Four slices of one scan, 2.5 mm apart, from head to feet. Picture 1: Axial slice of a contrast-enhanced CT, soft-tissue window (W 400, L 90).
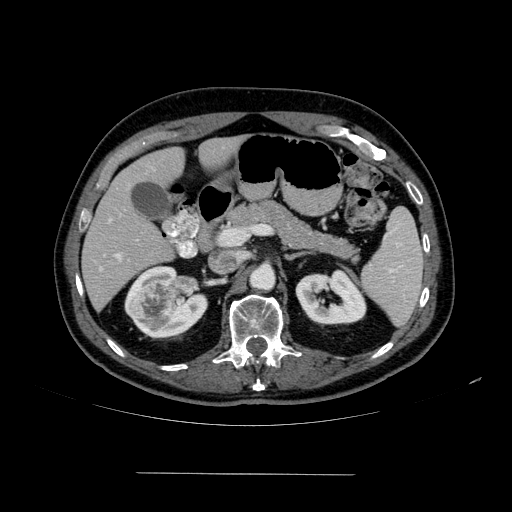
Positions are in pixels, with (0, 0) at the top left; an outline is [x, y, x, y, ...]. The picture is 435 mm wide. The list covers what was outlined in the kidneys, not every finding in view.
The picture shows a right renal mass, 47 × 38 mm, mean 125 HU; outline [154, 279, 169, 280, 176, 283, 178, 287, 176, 311, 168, 320, 154, 321, 139, 319, 132, 316, 129, 312, 128, 306, 130, 301, 148, 281]. The right kidney is seen; outline [167, 266, 194, 282, 198, 291, 207, 298, 207, 308, 199, 320, 184, 332, 155, 338, 143, 334, 125, 312, 125, 298, 132, 283, 150, 268]. Left kidney: 63 × 48 mm; outline [337, 270, 342, 271, 364, 299, 364, 315, 347, 323, 328, 324, 312, 320, 298, 300, 296, 288, 306, 275, 329, 276].
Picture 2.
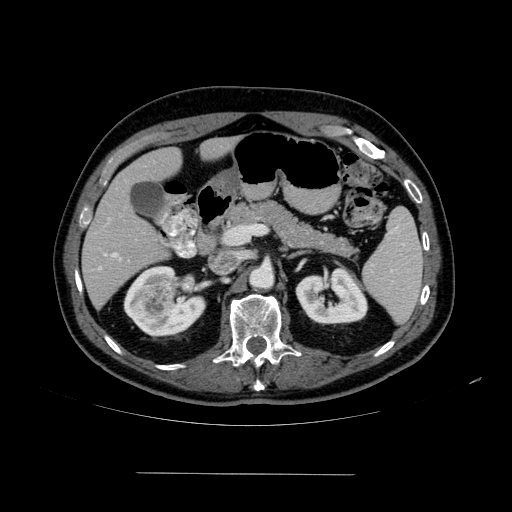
The picture shows a right renal mass, 39 × 31 mm, averaging 130 HU; outline [164, 282, 171, 284, 174, 291, 174, 305, 169, 314, 160, 317, 153, 317, 134, 312, 133, 306, 147, 284]. The picture shows the right kidney, outline [148, 268, 172, 268, 176, 275, 192, 283, 194, 294, 204, 298, 206, 304, 203, 312, 183, 331, 174, 335, 148, 335, 126, 314, 125, 294, 134, 279]. The picture shows the left kidney, 64 × 51 mm, about 185 HU; outline [336, 268, 342, 268, 350, 275, 365, 297, 367, 308, 365, 315, 359, 320, 349, 322, 323, 323, 313, 320, 307, 315, 298, 300, 296, 289, 298, 283, 312, 275, 323, 277, 325, 282, 321, 295, 325, 304, 335, 305, 339, 298, 331, 288, 329, 277].
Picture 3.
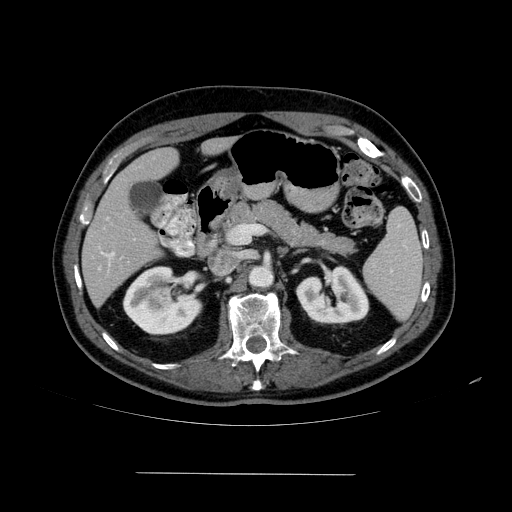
Edge of the right renal mass: 24 mm in long axis; outline [156, 286, 167, 287, 169, 289, 171, 304, 167, 308, 154, 311, 150, 310, 145, 300, 148, 290]. Right kidney: 68 × 60 mm; outline [158, 266, 171, 268, 174, 274, 191, 287, 188, 292, 193, 291, 202, 304, 201, 311, 188, 327, 165, 335, 152, 335, 143, 331, 125, 314, 123, 306, 125, 292, 131, 282, 146, 269]. The picture shows the left kidney, 64 × 49 mm, averaging 180 HU; outline [338, 267, 349, 269, 367, 298, 368, 308, 365, 317, 336, 323, 313, 320, 298, 299, 296, 291, 298, 285, 308, 277, 318, 277, 328, 303, 335, 305, 338, 299, 331, 285, 332, 271].
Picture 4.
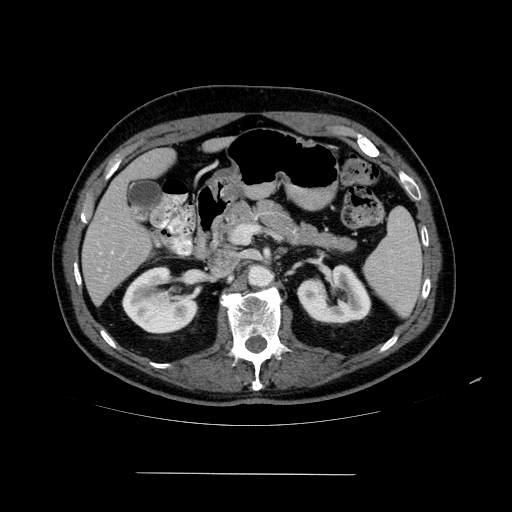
The outer part of the right renal mass is seen (14 mm in long axis); outline [162, 293, 166, 294, 167, 299, 166, 302, 162, 303, 152, 296, 154, 294]. The right kidney is seen (66 × 57 mm); outline [151, 268, 168, 268, 176, 280, 163, 284, 160, 287, 166, 289, 177, 285, 181, 287, 181, 292, 192, 293, 198, 308, 192, 320, 184, 327, 166, 333, 151, 333, 126, 314, 122, 304, 125, 290, 138, 275]. The picture shows the left kidney, 64 × 50 mm; outline [340, 265, 350, 268, 363, 283, 370, 299, 369, 311, 361, 319, 344, 322, 328, 322, 312, 318, 298, 298, 298, 286, 309, 279, 317, 280, 328, 302, 335, 305, 338, 299, 345, 296, 342, 291, 334, 286, 332, 272].
Tissue diagnosis of the right renal mass: renal cell carcinoma of the clear cell type.